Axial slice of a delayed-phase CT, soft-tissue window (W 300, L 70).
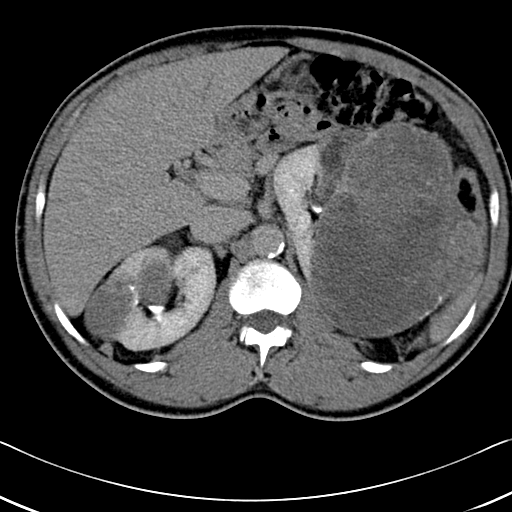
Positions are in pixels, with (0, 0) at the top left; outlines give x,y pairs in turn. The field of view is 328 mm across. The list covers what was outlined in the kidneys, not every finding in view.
- Right kidney: about 120 HU; outline (153,246,164,247,174,254,180,249,193,246,210,250,214,266,215,287,212,300,196,326,175,342,157,349,135,351,126,348,116,341,118,335,128,328,136,311,137,300,146,303,166,301,165,307,170,310,176,306,178,289,173,285,169,264,164,258,145,262,135,278,123,274,109,276,113,269,137,250)
- Left kidney: outline (314,144,319,150,320,179,329,190,319,215,310,212,314,223,305,275,276,200,274,173,283,156,300,147)
- Mass in the left kidney: 14.2 × 11.7 cm, mean 35 HU; outline (391,122,408,123,437,133,450,149,453,176,458,180,460,203,485,231,484,262,464,287,412,326,387,336,351,336,335,327,318,308,305,278,312,229,330,191,321,179,317,144,330,133,345,129,369,131)
Tissue diagnosis of the mass in the left kidney: papillary RCC.